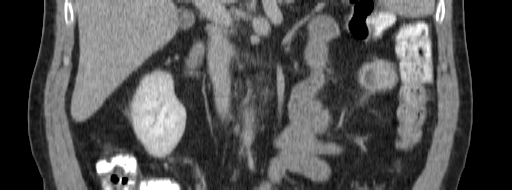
Coronal reformat of a contrast-enhanced CT (delayed phase), soft-tissue window.
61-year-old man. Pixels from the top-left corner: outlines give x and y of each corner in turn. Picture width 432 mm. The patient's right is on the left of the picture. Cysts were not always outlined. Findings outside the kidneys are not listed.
| Finding | Details | Position |
|---|---|---|
| Right kidney | 75 × 49 mm | <outline>158 68 171 74 175 94 186 114 182 135 171 153 165 156 151 156 137 138 129 117 129 104 141 77</outline> |
| Mass in the middle part of the left kidney | 34 × 28 mm | <outline>376 59 385 59 393 63 395 66 397 78 395 85 391 88 386 88 382 91 367 91 359 81 358 72 364 63 372 61</outline> |
Tissue diagnosis of the mass in the middle part of the left kidney: clear cell RCC.